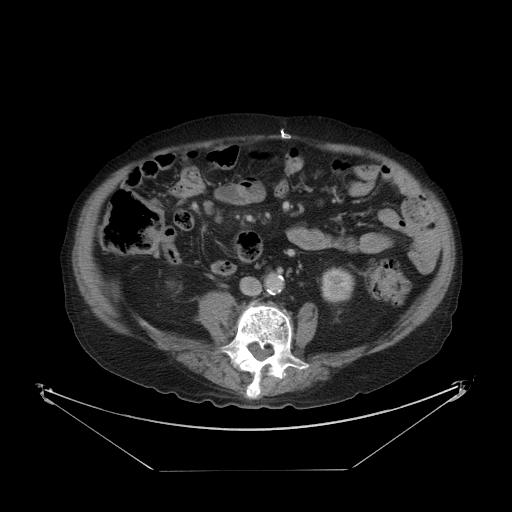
Picture 1: Venous-phase CT, axial slice, soft-tissue window (W 400, L 50).
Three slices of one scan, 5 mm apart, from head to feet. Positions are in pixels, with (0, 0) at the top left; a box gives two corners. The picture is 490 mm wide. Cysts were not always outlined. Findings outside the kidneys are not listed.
FINDINGS:
1. Right kidney: 9 × 7 mm; box x1=167 y1=281 x2=175 y2=288.
2. The left kidney is seen (36 mm in long axis, mean 80 HU); box x1=321 y1=267 x2=354 y2=302.
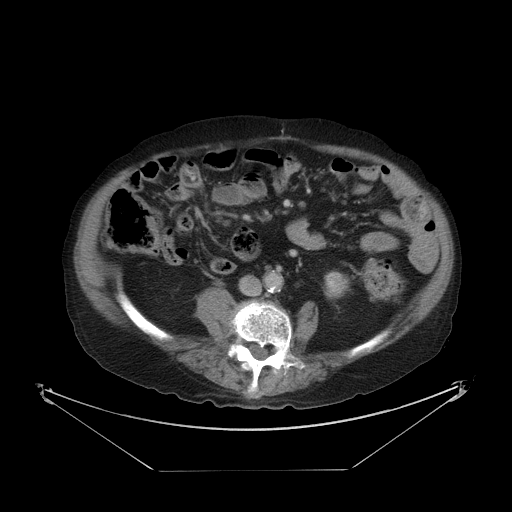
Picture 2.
FINDINGS: The picture shows the left kidney, 28 × 27 mm, mean 65 HU; box x1=324 y1=271 x2=349 y2=298.
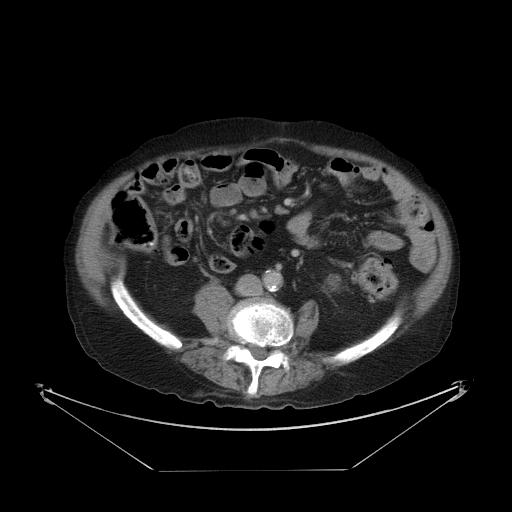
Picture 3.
FINDINGS: The picture shows the left kidney, 17 × 14 mm, mean 5 HU; box x1=326 y1=274 x2=340 y2=290.